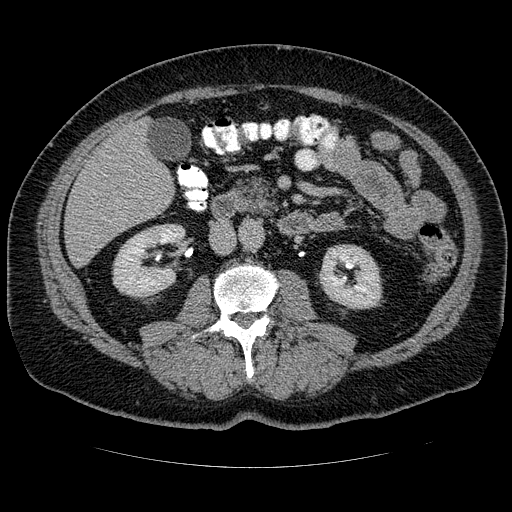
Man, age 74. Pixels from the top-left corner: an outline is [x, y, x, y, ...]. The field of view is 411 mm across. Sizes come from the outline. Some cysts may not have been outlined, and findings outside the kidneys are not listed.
FINDINGS:
1. Right kidney: 73 × 51 mm; outline [175, 223, 183, 226, 187, 246, 179, 259, 180, 268, 175, 282, 162, 291, 145, 297, 120, 293, 112, 282, 112, 266, 121, 245, 131, 236, 154, 225].
2. The picture shows the left kidney, 61 × 48 mm; outline [348, 244, 361, 247, 369, 252, 378, 267, 381, 281, 381, 296, 378, 305, 355, 309, 329, 299, 323, 291, 319, 278, 322, 259, 327, 249, 335, 245].
Axial slice of a contrast-enhanced CT (delayed phase), soft-tissue window.